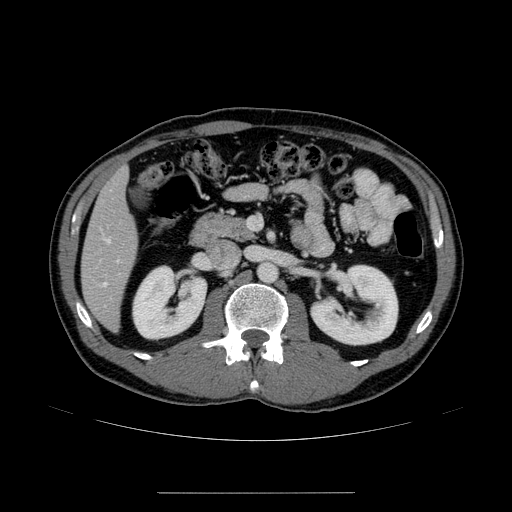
Picture 1: Contrast-enhanced CT, axial slice, soft-tissue window (W 400, L 90).
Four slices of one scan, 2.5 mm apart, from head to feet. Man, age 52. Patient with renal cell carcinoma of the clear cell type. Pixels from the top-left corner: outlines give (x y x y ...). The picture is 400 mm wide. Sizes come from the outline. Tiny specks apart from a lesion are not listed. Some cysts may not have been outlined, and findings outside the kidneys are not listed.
| Finding | Details | Position |
|---|---|---|
| Right kidney | 67 × 53 mm | outline (164 265 185 276 203 276 206 283 204 303 194 323 176 335 155 340 147 339 138 333 133 322 133 298 140 283 151 270) |
| Left kidney | 70 × 63 mm | outline (361 264 378 269 390 279 396 292 398 310 395 328 389 337 371 344 354 346 325 334 313 321 310 309 316 300 332 295 345 311 351 309 357 319 363 319 364 311 370 304 346 299 336 288 349 267) |
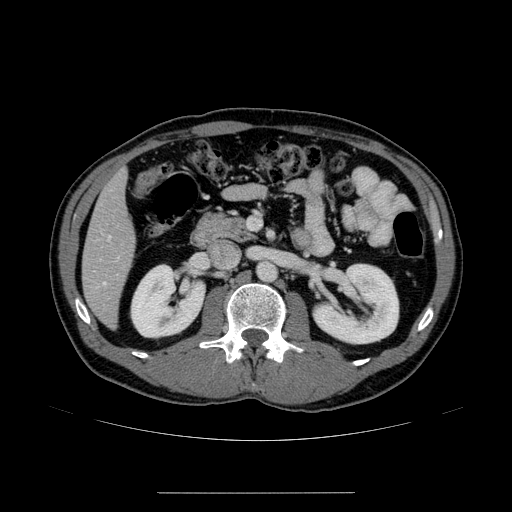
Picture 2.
| Finding | Details | Position |
|---|---|---|
| Right kidney | 66 × 53 mm, about 190 HU | outline (165 264 180 272 181 277 204 280 205 292 200 311 179 333 149 338 136 330 130 313 133 294 142 276 152 268) |
| Left kidney | 69 × 64 mm | outline (356 263 373 265 390 276 399 305 398 319 393 333 368 344 350 344 329 335 318 327 312 314 314 304 331 294 343 308 349 307 356 315 362 314 352 300 337 289 339 278 349 265) |
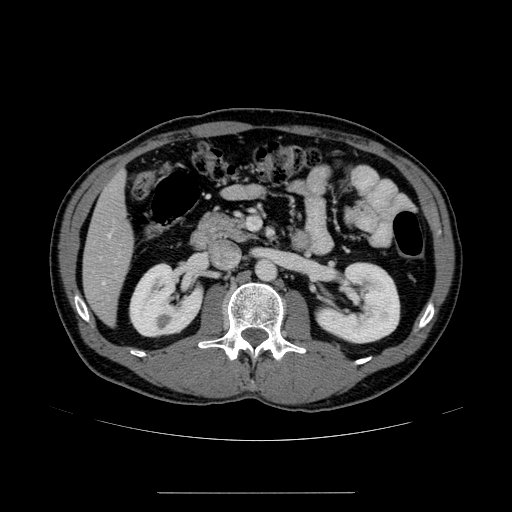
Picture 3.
| Finding | Details | Position |
|---|---|---|
| Right kidney | 62 × 54 mm, about 185 HU | outline (164 263 177 269 181 277 189 284 202 286 203 296 201 305 192 321 179 332 154 337 144 336 134 329 131 322 130 301 140 277 152 266) |
| Left kidney | 69 × 64 mm | outline (367 262 380 266 392 277 400 305 399 320 392 333 378 340 352 343 321 328 316 321 315 312 331 295 339 307 359 311 358 307 339 292 337 280 349 264) |
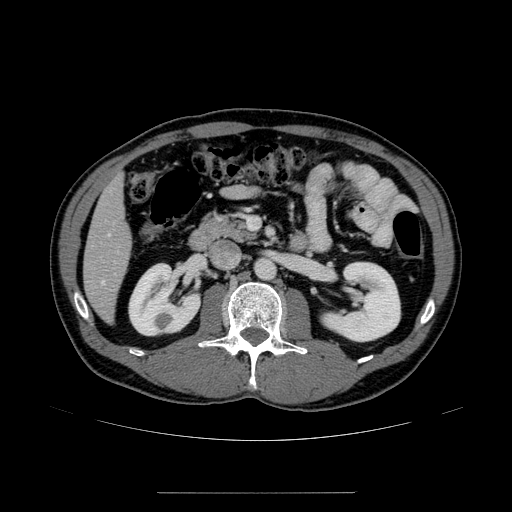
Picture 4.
| Finding | Details | Position |
|---|---|---|
| Right kidney | 60 × 54 mm | outline (165 263 180 274 177 288 180 288 183 279 188 285 182 294 191 289 200 293 200 306 189 323 179 331 153 336 143 335 130 321 129 300 138 278 153 265) |
| Left kidney | 67 × 63 mm | outline (354 261 372 262 386 269 396 283 401 314 396 328 372 341 351 341 325 328 320 322 320 315 325 311 353 309 347 294 341 288 344 268) |